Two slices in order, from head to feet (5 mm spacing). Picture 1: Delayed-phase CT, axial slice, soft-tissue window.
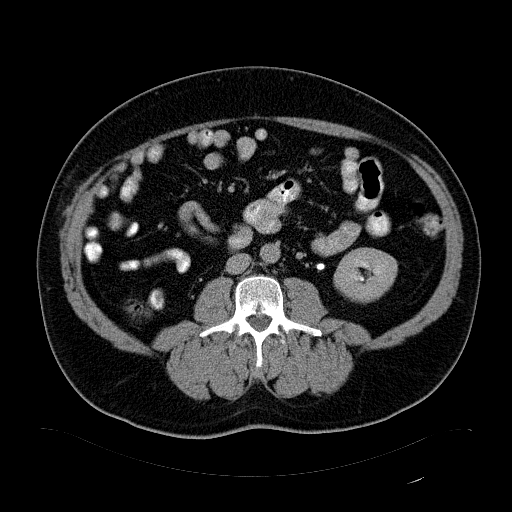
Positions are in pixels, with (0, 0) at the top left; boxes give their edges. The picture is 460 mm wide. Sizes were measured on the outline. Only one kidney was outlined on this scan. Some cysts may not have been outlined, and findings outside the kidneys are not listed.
FINDINGS: The picture shows the left kidney, 60 mm in long axis; box (left=333, top=247, right=397, bottom=303).
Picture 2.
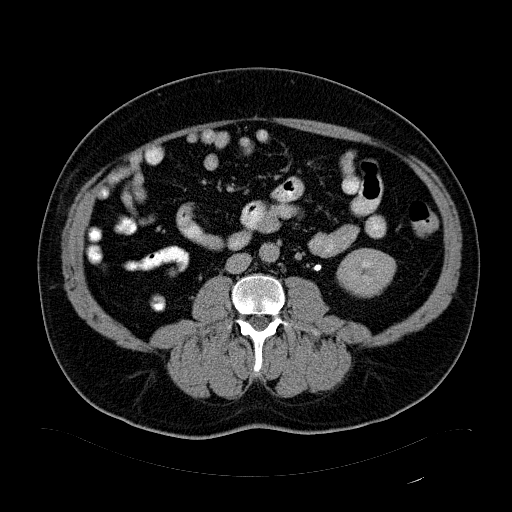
FINDINGS: Left kidney: 56 × 44 mm; box (left=337, top=248, right=396, bottom=297).